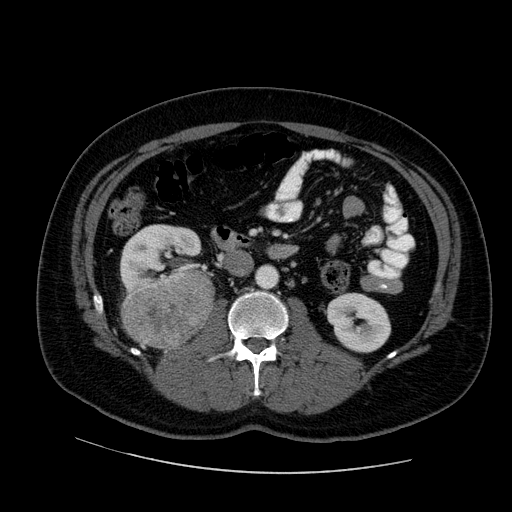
TECHNIQUE: Contrast-enhanced CT, axial slice, soft-tissue window (W 450, L 110).
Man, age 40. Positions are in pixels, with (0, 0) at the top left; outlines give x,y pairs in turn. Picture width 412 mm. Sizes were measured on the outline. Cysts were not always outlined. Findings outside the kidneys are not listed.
FINDINGS:
1. Right kidney: 75 mm in long axis; outline (154,224,186,227,198,234,201,250,192,258,202,264,201,270,177,269,166,276,146,278,127,294,120,279,119,263,122,249,131,236,143,227).
2. The picture shows the region outlined for the mass in the right kidney, outline (188,269,200,270,211,279,214,296,208,318,198,333,179,348,159,349,141,345,124,331,120,306,126,295,139,282).
3. Left kidney: 56 × 44 mm, mean 175 HU; outline (355,293,377,301,387,314,390,334,378,349,365,352,343,346,327,318,327,308,331,300,340,295).
IMPRESSION: Pathology of the mass in the right kidney: clear cell renal cell carcinoma.